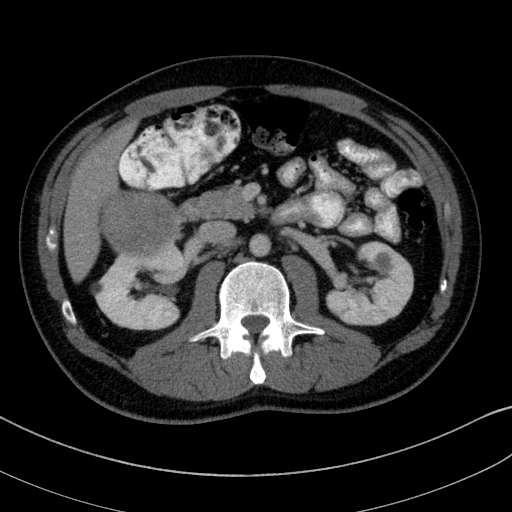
Venous-phase CT, axial slice, soft-tissue window, mean of 3 thin slices.
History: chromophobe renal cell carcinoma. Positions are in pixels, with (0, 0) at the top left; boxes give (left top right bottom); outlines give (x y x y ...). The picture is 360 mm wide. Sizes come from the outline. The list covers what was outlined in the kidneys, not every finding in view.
Right renal cyst: 10 × 8 mm; box (91 282 102 294). The right kidney is seen (73 mm in long axis); outline (175 240 186 264 185 273 175 284 175 304 179 310 177 321 158 330 132 330 112 323 100 311 94 295 101 291 103 285 98 280 117 254 134 258 153 257 166 243). Mass in the right kidney: 58 × 48 mm; outline (122 191 157 193 172 202 179 214 179 236 153 256 134 257 117 253 103 234 102 210 112 196). The picture shows the left kidney, outline (368 242 386 244 410 264 413 273 413 288 410 298 397 316 380 324 358 325 342 321 328 308 326 294 334 288 338 279 342 276 347 276 356 289 370 288 381 275 378 271 370 268 366 261 358 259 357 250 360 245).